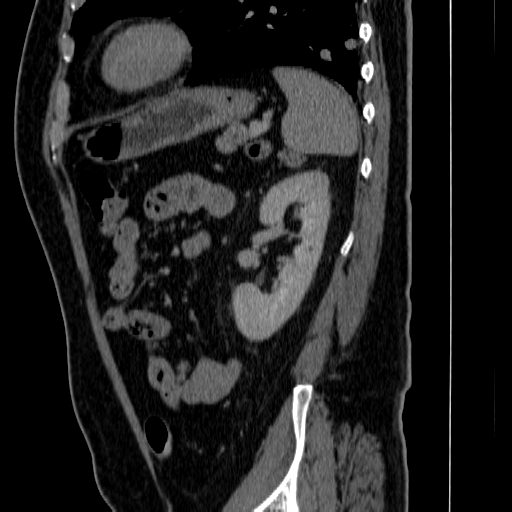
Venous-phase CT, sagittal reformat, soft-tissue window.
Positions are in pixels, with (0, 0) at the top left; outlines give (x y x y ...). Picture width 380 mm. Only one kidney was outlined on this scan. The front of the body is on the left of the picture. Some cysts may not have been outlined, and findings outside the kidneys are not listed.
Left kidney: outline (307 170 321 170 328 179 330 211 314 276 299 307 279 330 262 341 251 341 240 333 231 308 233 288 240 283 255 283 262 272 263 281 260 287 262 291 270 290 273 278 278 274 278 256 289 255 299 241 295 236 289 239 288 235 284 233 267 243 266 252 259 255 253 245 253 237 265 227 259 220 262 199 269 188 283 178).